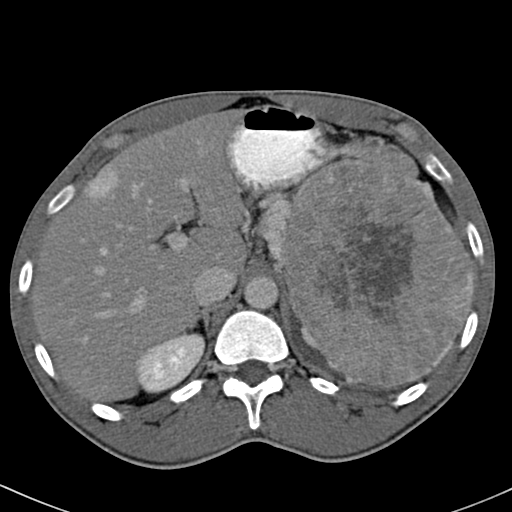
Picture 1: Contrast-enhanced CT, axial slice, soft-tissue window (W 450, L 110).
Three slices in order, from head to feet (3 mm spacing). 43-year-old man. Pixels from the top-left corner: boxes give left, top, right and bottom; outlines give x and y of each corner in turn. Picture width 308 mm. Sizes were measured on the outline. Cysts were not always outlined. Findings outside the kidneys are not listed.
Right kidney: 49 mm in long axis, mean 195 HU; <outline>184 333 202 335 205 341 202 357 186 379 162 392 148 393 142 390 137 377 136 362 149 346</outline>. Region outlined for the mass in the left kidney: <outline>341 159 382 159 392 162 430 192 463 245 473 268 470 306 451 347 428 374 393 389 374 390 362 384 349 383 343 375 329 368 318 350 305 342 302 324 295 316 290 303 284 269 273 252 274 229 292 193 314 172</outline>.
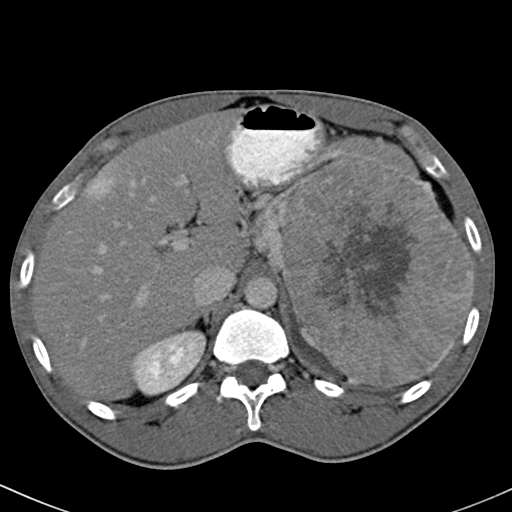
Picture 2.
Right kidney: 53 × 31 mm, averaging 200 HU; <outline>195 329 205 335 206 344 200 362 181 384 155 395 145 395 137 389 132 376 131 362 138 351 153 341 182 330</outline>. Region outlined for the mass in the left kidney: <outline>341 158 382 159 392 162 417 179 432 193 473 262 471 301 453 347 432 372 392 389 376 390 369 385 350 383 308 344 293 312 282 274 272 258 273 240 278 227 277 214 284 199 308 174</outline>.
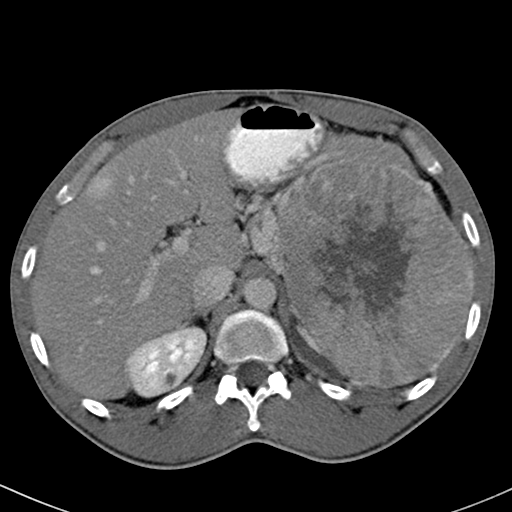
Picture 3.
The picture shows the right kidney, 56 × 34 mm, averaging 215 HU; <outline>191 325 201 328 206 332 206 347 195 369 177 388 149 398 138 395 133 390 125 370 125 362 127 356 143 341 174 329 190 327</outline>. Right renal cyst: 9 mm in long axis; <box>164 373 176 385</box>. The picture shows the region outlined for the mass in the left kidney, <outline>341 158 377 159 398 164 413 173 432 192 463 239 471 257 473 291 458 342 432 372 391 388 358 387 310 347 290 308 283 275 273 266 275 214 279 198 298 179 324 163</outline>.
Tissue diagnosis of the mass in the left kidney: chromophobe renal cell carcinoma.